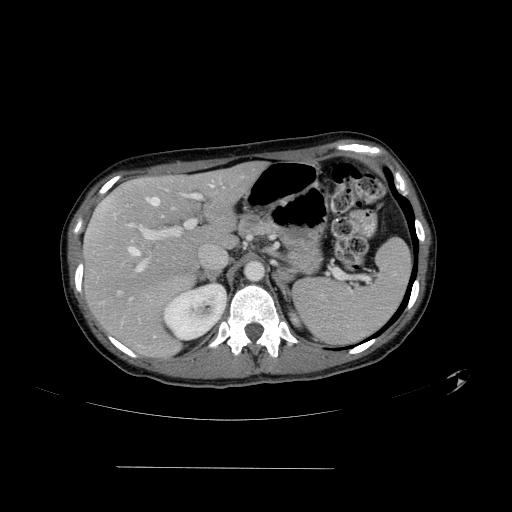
Picture 1: Axial slice of a venous-phase CT, soft-tissue window (W 400, L 90).
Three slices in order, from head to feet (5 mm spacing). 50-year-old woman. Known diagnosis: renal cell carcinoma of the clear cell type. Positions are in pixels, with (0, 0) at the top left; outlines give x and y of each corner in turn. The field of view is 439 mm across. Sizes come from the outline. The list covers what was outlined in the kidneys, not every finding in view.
- Right kidney: 61 × 41 mm, about 200 HU; <outline>209 283 223 285 226 290 225 308 216 323 204 335 183 340 167 328 163 311 173 297</outline>
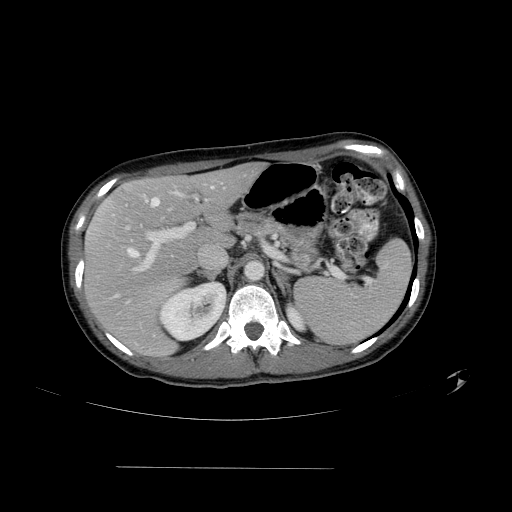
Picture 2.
| Finding | Details | Position |
|---|---|---|
| Right kidney | 64 mm in long axis, about 195 HU | <outline>200 283 222 283 226 291 225 305 215 323 197 338 180 340 165 331 159 320 159 312 168 297</outline> |
| Left kidney | mean 185 HU | <outline>287 305 292 305 303 320 303 329 292 324 287 317</outline> |
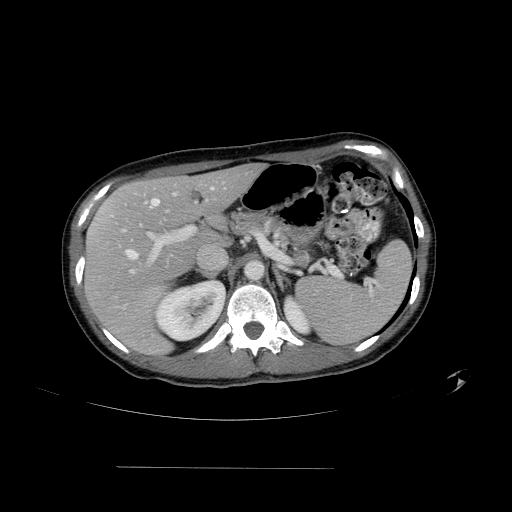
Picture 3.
| Finding | Details | Position |
|---|---|---|
| Right kidney | 68 × 46 mm | <outline>211 280 223 283 225 299 219 316 199 337 180 341 169 338 158 328 155 311 160 300 172 290</outline> |
| Left kidney | averaging 200 HU | <outline>289 296 293 297 297 303 299 304 303 311 310 326 310 332 304 333 297 331 290 324 285 316 283 309 283 302 285 297</outline> |